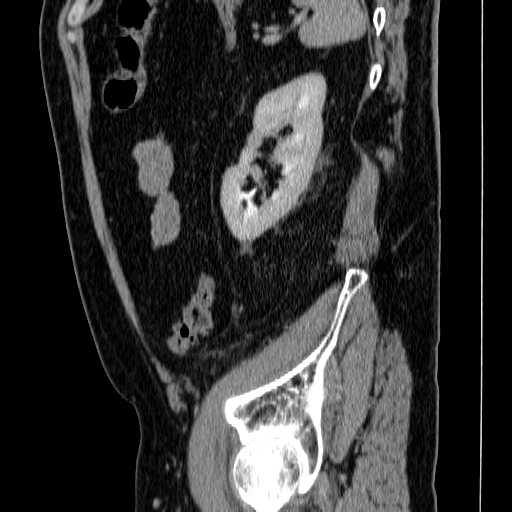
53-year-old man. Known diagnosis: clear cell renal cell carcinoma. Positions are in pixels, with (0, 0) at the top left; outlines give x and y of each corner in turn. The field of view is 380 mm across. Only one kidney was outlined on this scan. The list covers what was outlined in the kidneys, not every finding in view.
- Left kidney: <outline>304 73 320 73 326 87 321 114 322 135 320 150 308 185 296 206 280 218 276 225 252 241 241 242 231 234 220 206 222 176 227 167 237 161 252 131 255 109 259 99 273 89</outline>
Sagittal reformat of a delayed-phase CT, soft-tissue window (W 350, L 50).